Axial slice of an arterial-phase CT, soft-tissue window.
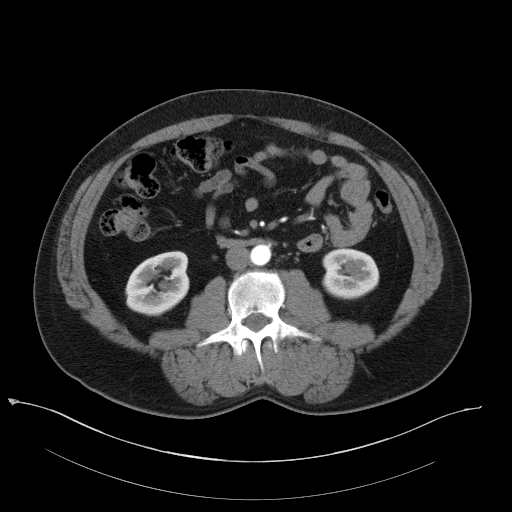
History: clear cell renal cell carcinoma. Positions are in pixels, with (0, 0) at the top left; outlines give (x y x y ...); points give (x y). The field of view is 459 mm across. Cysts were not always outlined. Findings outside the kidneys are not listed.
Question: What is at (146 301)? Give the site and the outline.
Answer: Right kidney, 7.1 × 5.0 cm; outline (170 251 186 254 189 286 178 304 157 315 142 314 128 308 126 284 136 265 145 259).
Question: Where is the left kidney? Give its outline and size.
Answer: Outline (334 249 354 249 370 255 379 274 376 288 354 299 342 299 329 294 321 282 326 271 322 263 323 257), 5.5 × 4.7 cm.